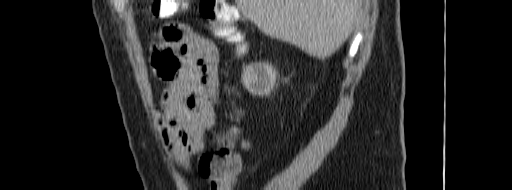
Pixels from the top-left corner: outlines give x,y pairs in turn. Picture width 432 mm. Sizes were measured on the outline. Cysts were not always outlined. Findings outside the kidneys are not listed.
FINDINGS: Tumor in the middle part of the left kidney: 32 × 29 mm, mean 65 HU; outline (252,62,266,62,275,68,275,84,269,94,253,94,245,88,242,81,244,66).
IMPRESSION: The tumor in the middle part of the left kidney proved to be clear cell RCC.
Contrast-enhanced CT (delayed phase), sagittal reformat, soft-tissue window (W 400, L 50).